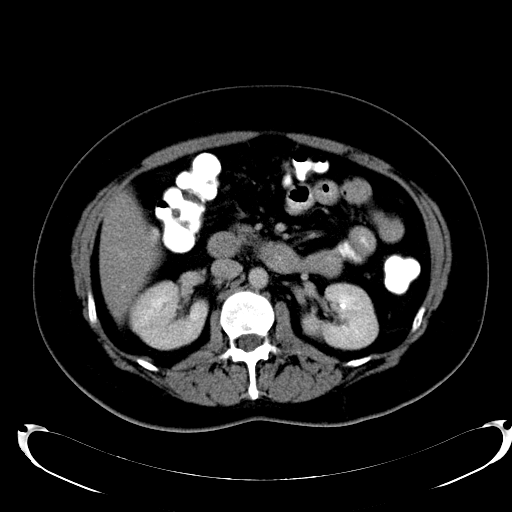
Picture 1: Contrast-enhanced CT, axial slice, soft-tissue window (W 300, L 70).
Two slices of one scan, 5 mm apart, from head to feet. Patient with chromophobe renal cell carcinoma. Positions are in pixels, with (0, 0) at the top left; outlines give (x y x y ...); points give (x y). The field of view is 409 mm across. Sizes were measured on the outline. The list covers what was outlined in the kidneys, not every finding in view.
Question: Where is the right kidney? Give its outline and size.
Answer: Outline (167 280 188 288 192 293 191 302 195 298 207 300 207 314 196 339 186 345 165 350 146 345 131 330 129 314 132 303 139 293 149 286), 6.6 cm in long axis.
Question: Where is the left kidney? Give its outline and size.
Answer: Outline (339 283 356 285 371 300 378 330 376 338 368 345 344 349 307 334 301 325 302 315 315 308 318 318 331 319 331 315 324 314 320 304 326 287), 6.3 × 5.2 cm.
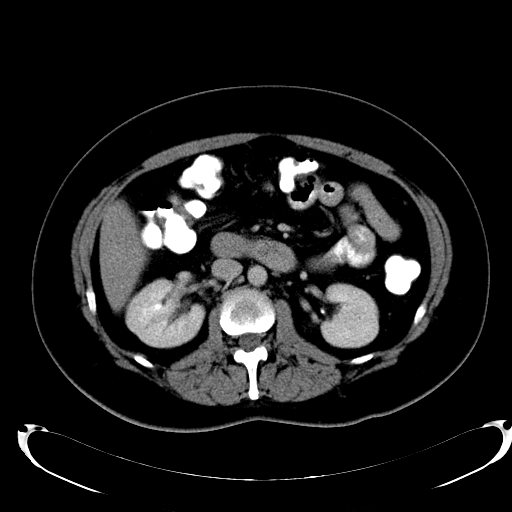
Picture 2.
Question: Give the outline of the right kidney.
Answer: Outline (163 278 184 285 188 293 183 298 201 304 205 309 199 330 192 339 181 345 147 345 128 329 125 322 125 310 132 296 157 279), 6.5 × 5.6 cm.
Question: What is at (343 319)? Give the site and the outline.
Answer: Left kidney, 5.6 × 5.1 cm, averaging 125 HU; outline (353 285 366 291 374 300 378 329 370 342 358 347 342 347 325 341 319 322 330 316 335 308 325 299 329 286).